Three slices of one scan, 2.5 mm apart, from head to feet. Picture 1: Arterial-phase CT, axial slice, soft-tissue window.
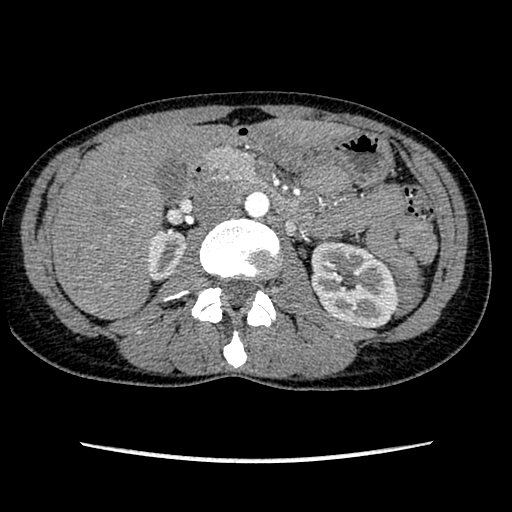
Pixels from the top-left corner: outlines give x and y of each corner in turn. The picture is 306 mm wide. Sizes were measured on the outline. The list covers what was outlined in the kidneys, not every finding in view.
- Right kidney: 33 × 22 mm; <outline>172 230 181 233 185 238 186 246 180 261 172 275 162 280 153 280 149 276 147 261 150 240 161 231</outline>
- Left kidney: 62 mm in long axis; <outline>332 242 363 248 388 267 398 300 395 310 385 324 378 326 350 324 335 318 324 309 311 282 311 258 316 246</outline>
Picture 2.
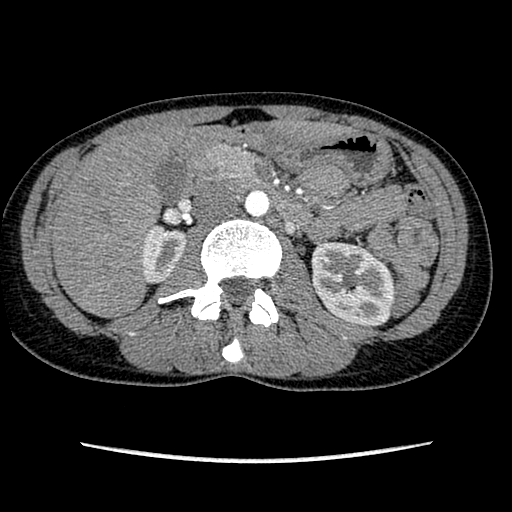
- Right kidney: 38 mm in long axis; <outline>157 225 183 231 185 233 185 249 171 275 165 280 149 284 143 277 140 264 140 252 145 235 150 228</outline>
- Left kidney: 61 × 44 mm; <outline>327 242 348 243 363 248 388 267 393 282 393 300 388 318 383 324 351 323 326 309 312 281 311 259 316 246</outline>
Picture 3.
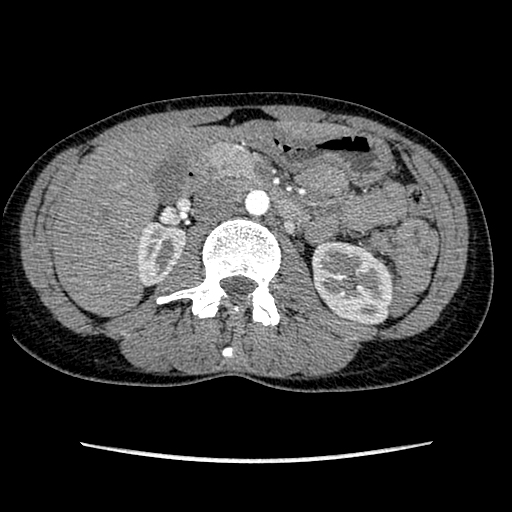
- Right kidney: 41 × 27 mm; <outline>150 222 181 227 185 231 186 238 176 264 161 282 145 286 139 280 137 248 143 227</outline>
- Left kidney: 60 mm in long axis; <outline>327 242 349 243 363 248 383 262 392 281 392 298 387 316 380 323 359 323 342 318 329 309 317 291 312 257 317 246</outline>